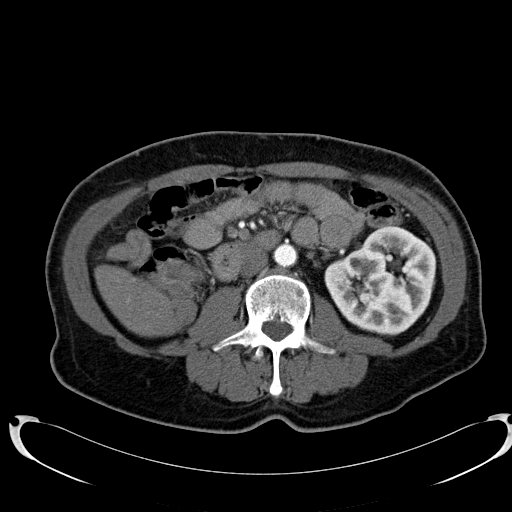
Arterial-phase CT, axial slice, soft-tissue window (W 400, L 90).
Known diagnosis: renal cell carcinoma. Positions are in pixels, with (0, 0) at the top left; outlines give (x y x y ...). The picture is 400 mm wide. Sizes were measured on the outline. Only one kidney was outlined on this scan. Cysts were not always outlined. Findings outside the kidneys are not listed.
The picture shows the left kidney, 8.9 × 8.2 cm; outline (386 227 403 228 431 248 435 257 434 280 426 307 415 323 395 334 374 332 351 323 332 300 325 284 325 270 330 263 361 248 373 230).